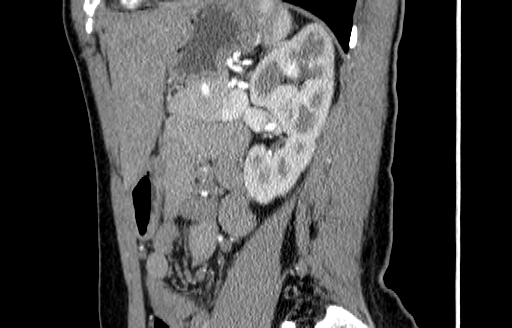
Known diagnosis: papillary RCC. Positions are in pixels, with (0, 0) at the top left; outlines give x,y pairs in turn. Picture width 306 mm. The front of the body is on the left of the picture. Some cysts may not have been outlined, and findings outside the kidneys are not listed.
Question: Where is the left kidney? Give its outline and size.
Answer: Outline (321,23,333,36,334,84,328,114,316,140,310,162,288,193,261,204,248,195,243,165,252,146,257,144,271,146,278,137,268,131,259,107,251,101,250,77,256,65,268,52,285,43,306,25), 11.4 × 5.1 cm.
Arterial-phase CT, sagittal reformat, soft-tissue window (W 350, L 50).